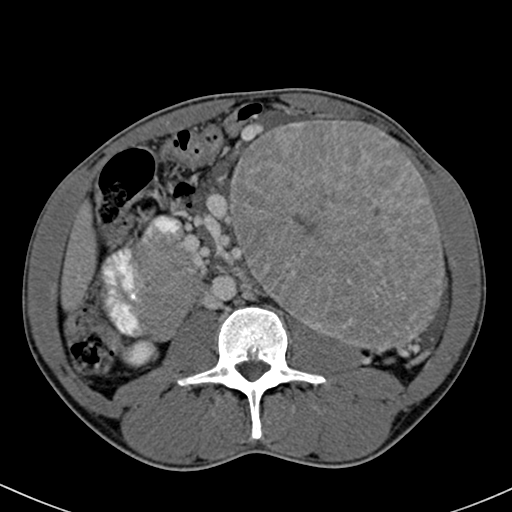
Picture 1: Axial slice of a contrast-enhanced CT, soft-tissue window (W 450, L 110).
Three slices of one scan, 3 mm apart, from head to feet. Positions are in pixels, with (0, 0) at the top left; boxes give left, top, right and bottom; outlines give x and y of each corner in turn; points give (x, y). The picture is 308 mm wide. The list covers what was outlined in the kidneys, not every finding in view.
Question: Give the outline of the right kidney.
Answer: <outline>141 338 145 338 152 340 153 343 156 344 157 349 157 355 156 359 151 361 145 365 136 368 130 367 123 362 121 358 121 353 122 350 127 344 131 343 132 341</outline>, 23 × 17 mm.
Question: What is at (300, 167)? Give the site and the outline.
Answer: Region outlined for the mass in the left kidney; <outline>308 120 356 121 365 123 387 137 408 159 427 194 438 226 445 281 439 306 432 321 423 333 404 347 377 353 314 331 285 311 252 276 232 227 229 195 239 157 245 147 264 132 287 123</outline>.
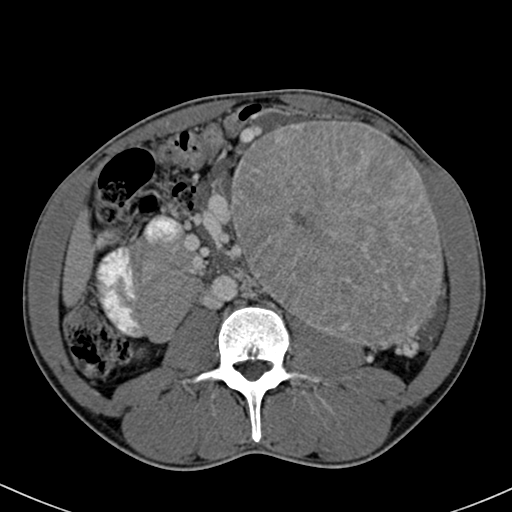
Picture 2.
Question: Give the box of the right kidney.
Answer: <box>135 348 145 358</box>, 8 × 6 mm.
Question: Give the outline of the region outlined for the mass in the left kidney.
Answer: <outline>313 120 354 121 373 128 402 149 417 173 432 208 443 259 443 284 433 316 413 337 381 349 345 342 318 331 293 316 260 287 249 271 234 230 231 194 234 173 245 149 264 133 290 123</outline>.
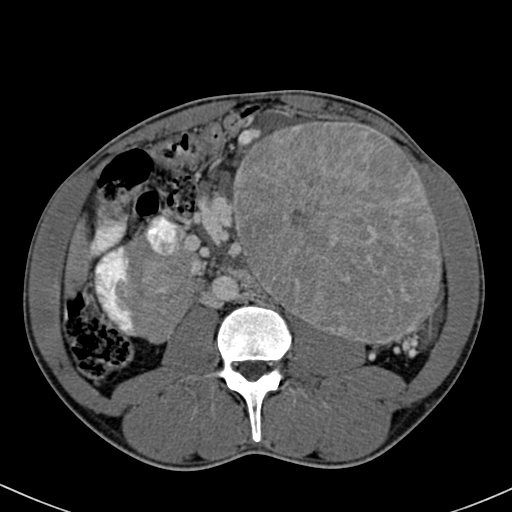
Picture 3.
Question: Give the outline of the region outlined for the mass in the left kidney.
Answer: <outline>309 121 355 122 372 128 402 149 417 174 433 214 441 259 440 289 434 309 417 331 381 345 345 339 315 328 285 311 260 286 250 272 237 235 233 193 234 178 245 153 254 142 269 133</outline>.
Tissue diagnosis of the mass in the left kidney: chromophobe renal cell carcinoma.